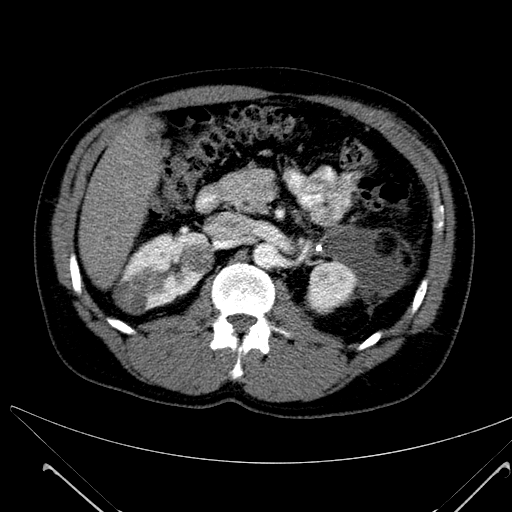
Picture 1: Axial slice of a contrast-enhanced CT, soft-tissue window (W 300, L 70).
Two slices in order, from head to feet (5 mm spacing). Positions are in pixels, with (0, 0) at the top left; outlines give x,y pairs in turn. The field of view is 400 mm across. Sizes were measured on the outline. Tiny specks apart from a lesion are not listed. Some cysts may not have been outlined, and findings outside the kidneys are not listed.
FINDINGS:
1. The picture shows a right renal cyst (no. 1), 32 mm in long axis; outline (137,277,145,279,149,283,150,288,147,303,143,313,138,314,129,313,124,311,115,303,112,297,112,289,118,281).
2. The picture shows the right kidney, outline (194,231,203,233,208,243,199,241,184,246,180,259,187,271,204,275,189,292,173,301,146,310,149,283,137,276,119,280,131,255,142,243,164,232,174,234).
3. A right renal cyst (no. 2) is seen (28 × 27 mm); outline (199,242,208,243,213,252,214,259,211,269,203,274,187,271,183,267,181,259,181,252,185,246).
4. The left kidney is seen (46 mm in long axis, about 135 HU); outline (336,259,350,269,358,286,345,304,327,314,317,314,306,304,309,276,319,263).
5. Left renal cyst or adjoining cysts: 62 × 40 mm, averaging 20 HU; outline (354,227,370,230,377,252,385,255,396,251,401,253,401,261,407,269,407,277,400,288,383,297,369,293,358,286,352,271,337,255,341,236,347,228).
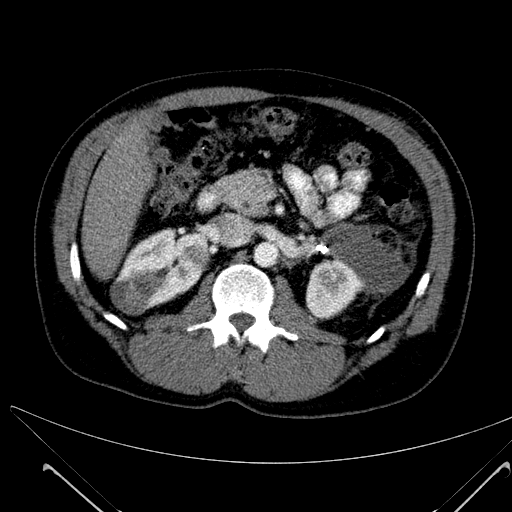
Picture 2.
FINDINGS:
1. The picture shows a right renal cyst (no. 1), 36 × 31 mm; outline (132,276,144,276,149,279,154,292,147,308,143,313,132,315,115,307,111,300,109,290,115,280).
2. The picture shows the right kidney, outline (173,228,204,235,207,250,204,246,193,244,182,253,192,267,203,272,189,290,174,299,148,308,155,291,148,278,132,275,115,279,133,246,159,230).
3. The picture shows a right renal cyst (no. 2), 23 × 18 mm; outline (194,245,204,246,209,253,210,260,205,271,193,267,185,260,183,253,186,248).
4. The picture shows the left kidney, 52 × 44 mm; outline (334,254,353,271,363,290,341,313,322,319,312,315,306,306,306,288,314,266,325,259,332,259).
5. The picture shows a left renal cyst or adjoining cysts, 62 × 40 mm, averaging 20 HU; outline (348,227,368,227,373,237,401,251,401,259,410,271,403,283,389,295,364,290,353,271,335,254,339,237).